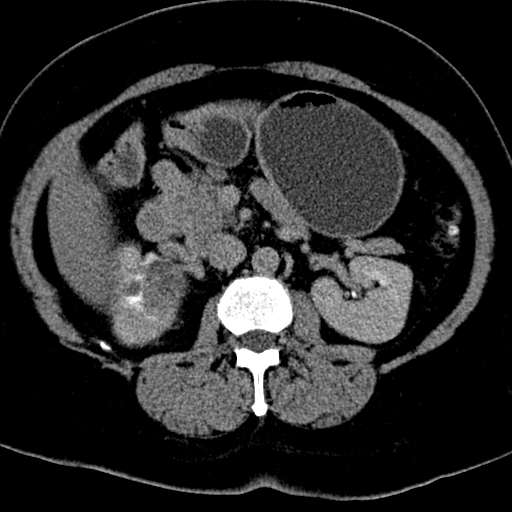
Picture 1: Delayed-phase CT, axial slice, soft-tissue window.
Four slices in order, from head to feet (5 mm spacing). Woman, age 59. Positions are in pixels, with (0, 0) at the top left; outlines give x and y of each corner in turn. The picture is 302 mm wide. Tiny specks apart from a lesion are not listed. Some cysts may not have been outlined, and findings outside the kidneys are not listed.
FINDINGS:
1. The picture shows the right kidney (part 1 of 2), <outline>112 314 113 319 113 329 115 330 118 338 120 339 120 340 114 335 113 332 113 324 112 320 110 318 110 315</outline>.
2. The picture shows the right kidney (part 2 of 2), <outline>123 241 134 241 139 244 142 253 152 253 157 255 154 261 147 264 142 269 139 277 124 279 118 286 118 278 114 271 116 267 114 249 118 244</outline>.
3. Right renal mass: 58 × 40 mm; <outline>158 257 182 264 187 288 178 306 176 321 157 338 141 345 122 342 114 329 113 306 119 298 118 288 121 283 139 277 142 269</outline>.
4. Left kidney: 62 mm in long axis; <outline>360 255 390 259 410 268 412 273 410 303 401 331 389 340 377 343 356 340 338 332 325 321 311 298 310 288 316 278 335 277 337 269 347 265 351 259</outline>.
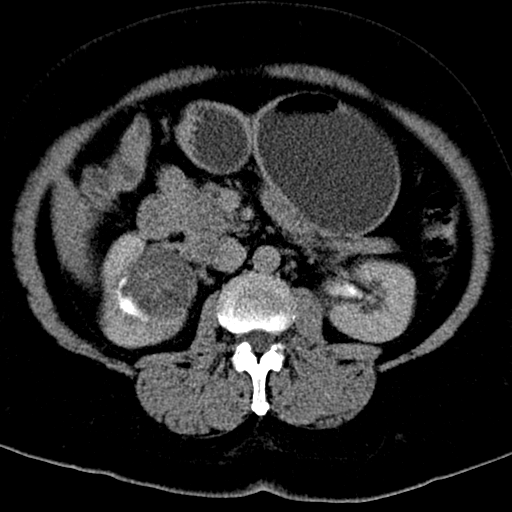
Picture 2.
FINDINGS:
1. Right kidney: <outline>135 231 143 236 147 243 151 244 127 266 118 288 118 312 113 315 109 327 124 346 110 340 100 323 103 291 100 267 113 240</outline>.
2. Right renal mass: 64 × 44 mm; <outline>163 244 177 252 192 269 196 277 196 293 189 306 185 321 173 336 140 346 124 345 110 327 113 315 119 313 119 289 124 273 150 245</outline>.
3. The picture shows the left kidney, 57 mm in long axis; <outline>372 258 402 264 410 269 415 280 415 302 410 321 399 335 387 341 367 342 339 331 328 317 325 290 338 280 343 271 362 259</outline>.
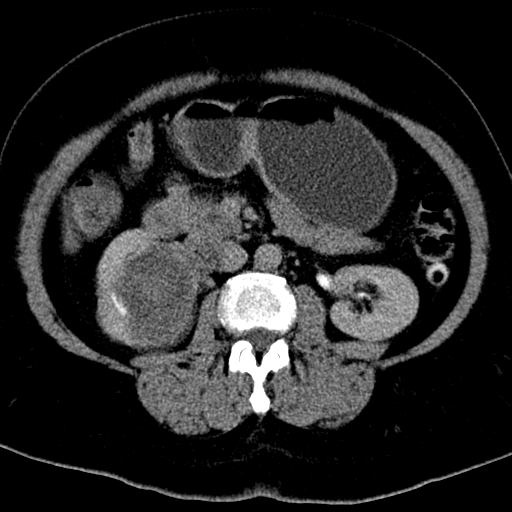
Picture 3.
FINDINGS:
1. The right kidney is seen; <outline>139 227 159 240 123 263 113 283 112 292 117 312 112 319 109 331 127 345 113 340 99 324 96 316 98 298 95 293 95 276 99 259 112 238 124 230</outline>.
2. The picture shows a right renal mass, 66 × 51 mm; <outline>156 241 171 244 188 258 197 272 198 289 193 322 186 336 168 349 137 349 123 342 121 336 122 321 113 288 123 263</outline>.
3. The left kidney is seen (54 × 48 mm); <outline>357 264 378 264 397 268 411 277 418 296 416 314 412 322 393 336 379 341 361 340 338 329 330 318 330 309 337 300 336 292 348 267</outline>.
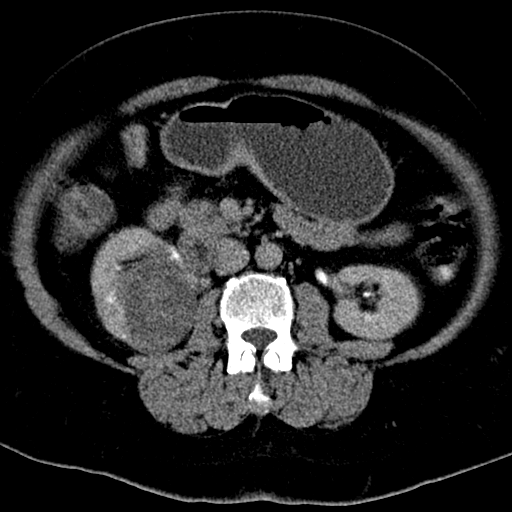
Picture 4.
FINDINGS:
1. Right kidney: <outline>143 226 164 240 150 244 122 263 109 283 109 294 115 311 108 319 114 331 123 341 107 332 96 313 90 284 91 268 96 252 110 234 123 227</outline>.
2. The picture shows a right renal mass, 67 mm in long axis; <outline>165 241 177 248 191 263 195 272 198 289 192 326 186 335 169 349 141 351 130 346 120 330 122 322 118 310 112 304 110 283 122 263 150 245</outline>.
3. The left kidney is seen (54 mm in long axis); <outline>356 264 374 264 397 268 407 273 420 293 421 304 415 319 408 327 383 340 370 340 352 335 339 326 333 317 333 310 337 301 336 294 343 280 347 267</outline>.
IMPRESSION: Pathology of the right renal mass: clear cell renal cell carcinoma.